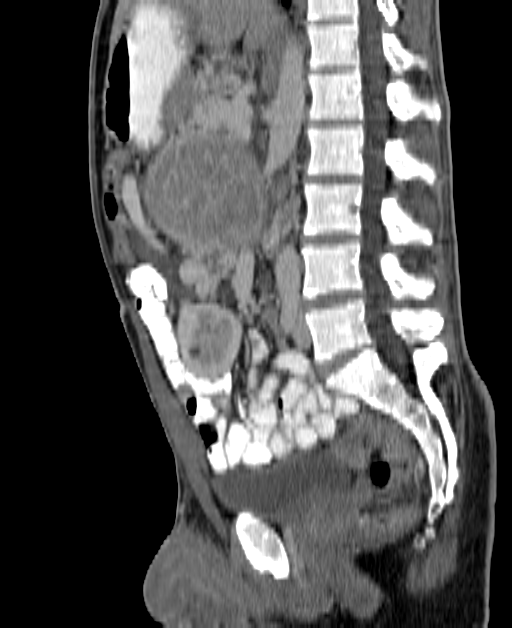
Contrast-enhanced CT, sagittal reformat, soft-tissue window (W 450, L 110).
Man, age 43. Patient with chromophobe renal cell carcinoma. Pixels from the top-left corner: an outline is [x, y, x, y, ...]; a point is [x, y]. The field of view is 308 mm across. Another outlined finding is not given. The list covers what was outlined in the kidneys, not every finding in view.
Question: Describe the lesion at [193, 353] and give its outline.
Answer: Cyst in the kidney, 8 × 7 mm, mean 30 HU; outline [195, 345, 197, 345, 200, 352, 198, 357, 194, 358, 191, 357, 188, 351].
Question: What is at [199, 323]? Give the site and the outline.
Answer: Left kidney, 51 × 40 mm, mean 140 HU; outline [184, 299, 212, 299, 232, 310, 242, 325, 242, 337, 235, 362, 227, 372, 214, 378, 206, 378, 193, 372, 183, 361, 178, 342, 177, 320, 179, 305].